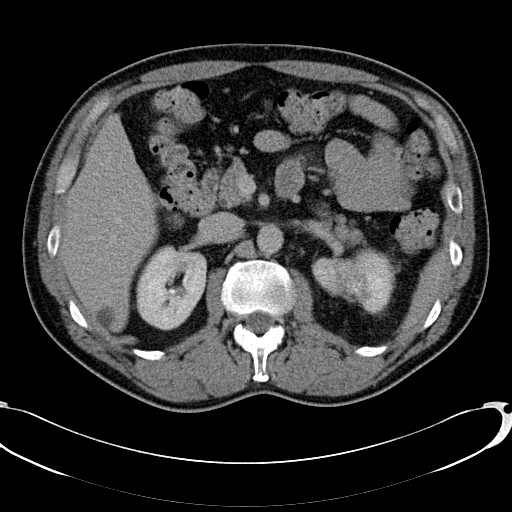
Picture 1: Contrast-enhanced CT (delayed phase), axial slice, soft-tissue window.
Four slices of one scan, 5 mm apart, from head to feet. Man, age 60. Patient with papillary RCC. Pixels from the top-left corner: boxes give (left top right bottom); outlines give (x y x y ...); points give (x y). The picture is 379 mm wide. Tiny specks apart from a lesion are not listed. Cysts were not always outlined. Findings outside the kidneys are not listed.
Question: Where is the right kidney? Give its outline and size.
Answer: Outline (165 245 177 249 182 246 199 252 205 256 207 266 206 283 200 300 185 321 170 329 149 324 141 318 136 304 136 286 142 268 150 255), 66 × 49 mm.
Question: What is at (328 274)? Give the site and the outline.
Answer: Region outlined as a mass in the upper pole of the left kidney; outline (332 263 338 267 341 277 337 283 336 288 332 287 327 289 316 281 313 268 315 264 323 265).
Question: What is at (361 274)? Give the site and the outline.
Answer: Left kidney; outline (367 247 385 253 393 265 395 281 386 308 379 314 371 314 347 295 330 294 316 281 327 290 336 288 342 277 338 267 331 262 315 263 313 274 313 261 321 257 348 258).
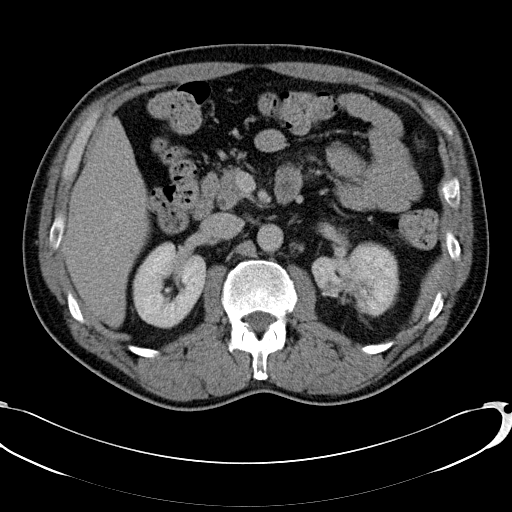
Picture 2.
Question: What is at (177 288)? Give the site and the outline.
Answer: Right kidney, 65 × 53 mm; outline (168 241 176 246 183 245 202 255 205 260 206 274 202 292 193 308 177 324 164 328 150 324 140 317 134 303 133 282 138 267 155 247).
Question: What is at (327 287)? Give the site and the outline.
Answer: Region outlined as a mass in the upper pole of the left kidney (part 1 of 2); outline (327 261 332 264 330 275 336 286 334 292 328 294 323 293 321 290 315 280 313 271 313 268 316 263 323 266).
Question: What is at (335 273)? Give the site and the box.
Answer: Region outlined as a mass in the upper pole of the left kidney (part 2 of 2); box (334 270 339 277).
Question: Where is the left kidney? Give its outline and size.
Answer: Outline (362 242 380 244 393 252 397 262 399 282 396 298 382 314 362 314 356 308 354 298 341 292 335 297 322 295 322 292 330 295 337 288 331 275 333 264 327 261 324 265 316 263 313 275 312 262 320 256 331 257 346 251 350 252), 68 mm in long axis.
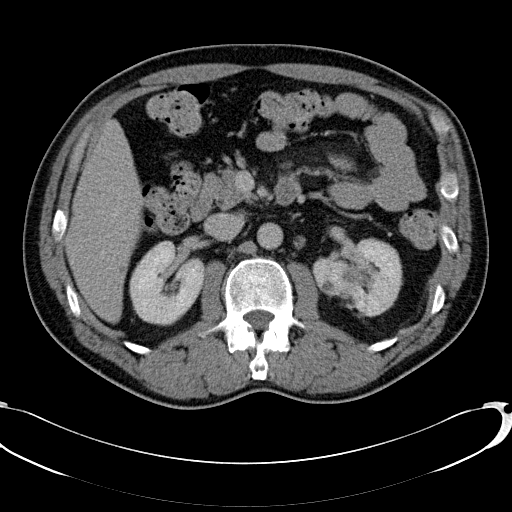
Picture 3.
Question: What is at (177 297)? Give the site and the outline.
Answer: Right kidney, 64 mm in long axis; outline (168 240 175 246 188 248 189 256 202 259 204 277 194 304 173 323 161 325 147 322 136 314 129 290 137 262 155 244).
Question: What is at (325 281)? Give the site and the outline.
Answer: Region outlined as a mass in the upper pole of the left kidney; outline (325 263 331 268 328 275 330 279 334 283 335 288 334 292 330 294 326 294 320 290 320 281 317 279 315 272 316 267 319 264 322 264).
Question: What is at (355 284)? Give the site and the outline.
Answer: Left kidney, 68 × 58 mm; outline (374 238 396 249 401 265 402 282 396 299 388 310 375 316 363 316 349 301 328 295 336 288 329 275 332 268 327 264 319 263 315 267 315 276 320 281 318 288 312 270 314 261 362 239).
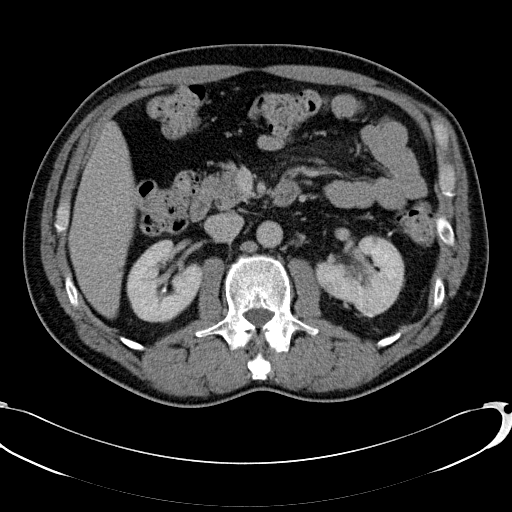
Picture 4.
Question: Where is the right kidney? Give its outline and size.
Answer: Outline (170 239 186 251 185 264 195 262 201 266 201 282 193 300 173 318 162 322 147 321 139 318 131 306 127 293 128 276 133 263 147 247 159 240), 64 × 53 mm.
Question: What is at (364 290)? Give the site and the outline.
Answer: Left kidney, 67 × 60 mm; outline (372 235 374 243 380 237 393 243 404 266 404 280 397 298 387 310 372 317 362 315 353 305 330 296 319 285 315 272 317 262 325 260 330 254 341 255 343 261 347 262 347 256 342 253 344 244 353 240 356 244 363 237).
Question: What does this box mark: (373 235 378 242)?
Answer: Outer part of the left renal cyst, 6 mm in long axis.